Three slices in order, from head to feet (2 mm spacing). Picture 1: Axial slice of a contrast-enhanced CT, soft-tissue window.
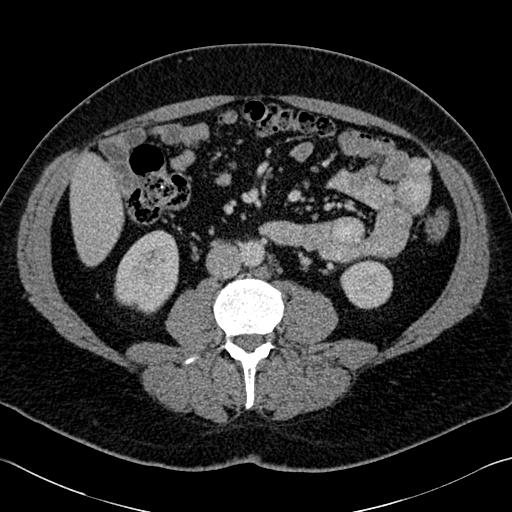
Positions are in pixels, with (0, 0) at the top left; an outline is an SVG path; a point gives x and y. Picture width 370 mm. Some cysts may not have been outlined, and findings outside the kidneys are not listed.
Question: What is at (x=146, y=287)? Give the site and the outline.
Answer: Right kidney, 61 × 44 mm; outline M162 230L173 238L176 247V281L162 305L154 311L146 312L116 300V275L122 257L139 238L149 232Z.
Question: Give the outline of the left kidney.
Answer: Outline M371 260L389 270L392 285L390 294L384 303L365 308L357 306L349 300L340 280L342 274L353 265Z, 38 mm in long axis.
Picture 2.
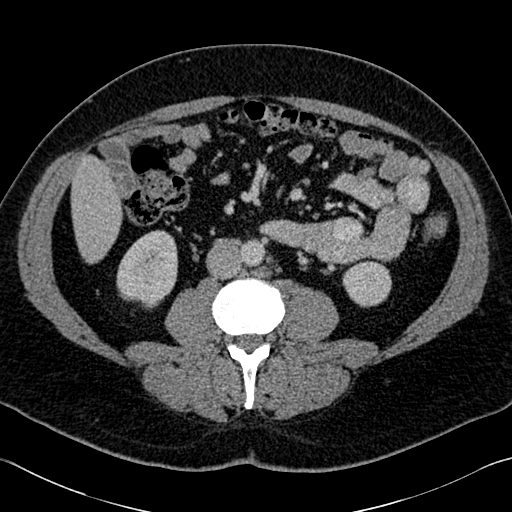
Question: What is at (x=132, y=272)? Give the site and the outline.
Answer: Right kidney, 58 × 43 mm; outline M162 230L168 233L175 245L176 276L169 294L157 305L147 308L139 302L119 297L117 273L121 259L136 240L146 233Z.
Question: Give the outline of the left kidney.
Answer: Outline M363 262H373L383 265L388 271L391 282L390 290L386 299L376 305L362 306L350 299L342 283V278L350 267Z, 36 × 33 mm.
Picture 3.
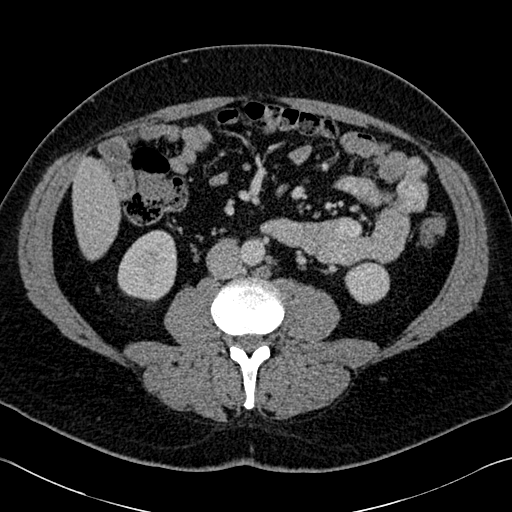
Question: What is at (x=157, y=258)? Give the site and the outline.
Answer: Right kidney, 54 × 41 mm; outline M160 230L170 235L174 244L176 265L173 282L168 292L156 300L130 296L121 291L118 283L121 260L138 238L150 231Z.
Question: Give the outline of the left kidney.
Answer: Outline M364 263H372L382 266L386 271L389 279L388 290L385 295L377 301L370 303H361L356 301L350 293L345 280L347 273L350 269Z, 33 × 31 mm.